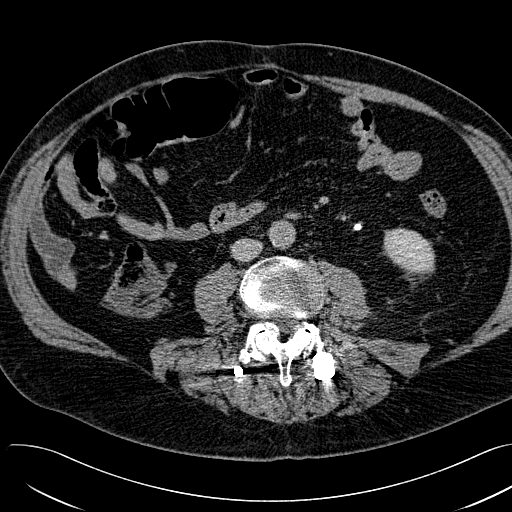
Picture 1: Axial slice of a contrast-enhanced CT (delayed phase), soft-tissue window.
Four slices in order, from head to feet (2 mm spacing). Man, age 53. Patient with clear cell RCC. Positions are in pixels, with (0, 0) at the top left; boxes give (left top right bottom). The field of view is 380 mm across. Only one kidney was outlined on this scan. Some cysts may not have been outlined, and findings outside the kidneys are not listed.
[{"finding": "left kidney", "details": "4.7 × 3.0 cm", "box": "(383 228 435 274)"}]
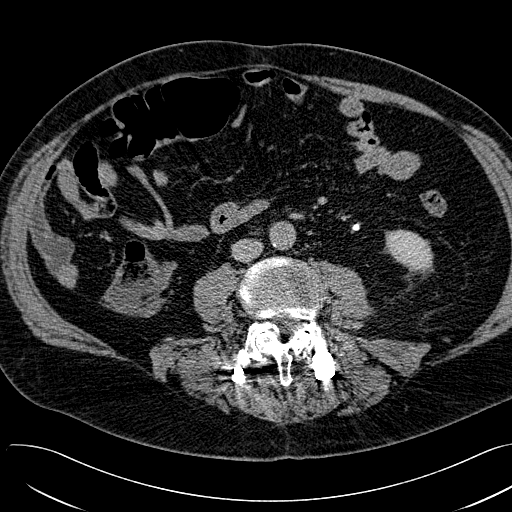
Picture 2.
[{"finding": "left kidney", "details": "4.5 × 2.7 cm", "box": "(385 229 433 273)"}]
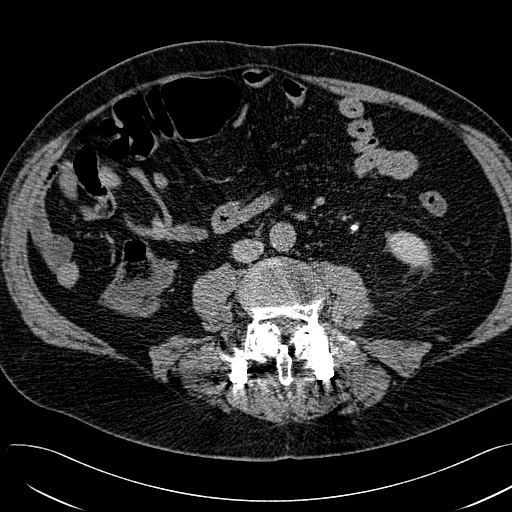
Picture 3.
[{"finding": "left kidney", "details": "4.0 × 2.3 cm", "box": "(386 230 430 269)"}]
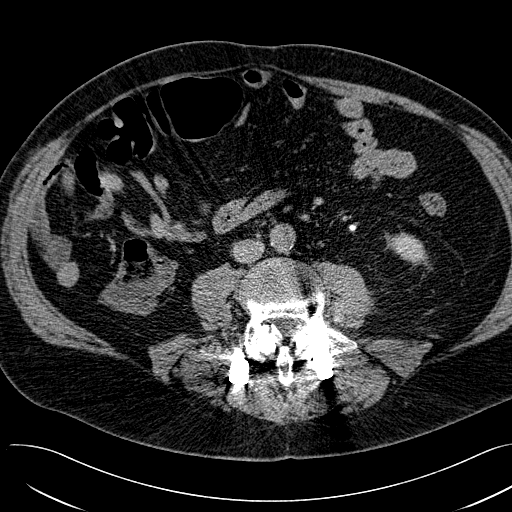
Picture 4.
[{"finding": "left kidney", "details": "3.3 × 1.9 cm", "box": "(388 232 427 264)"}]